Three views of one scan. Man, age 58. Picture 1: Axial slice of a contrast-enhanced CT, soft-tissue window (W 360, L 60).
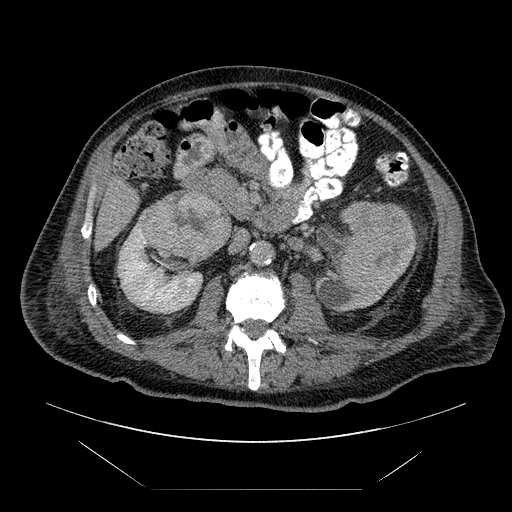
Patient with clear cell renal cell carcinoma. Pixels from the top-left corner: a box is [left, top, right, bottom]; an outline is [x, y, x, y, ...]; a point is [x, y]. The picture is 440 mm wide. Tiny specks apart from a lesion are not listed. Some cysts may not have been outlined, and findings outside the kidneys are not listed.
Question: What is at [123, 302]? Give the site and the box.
Answer: Outer part of the cyst in the right kidney, 11 × 5 mm; box [119, 300, 131, 307].
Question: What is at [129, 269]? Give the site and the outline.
Answer: Right kidney; outline [137, 221, 145, 240, 155, 250, 180, 258, 182, 262, 199, 263, 194, 269, 202, 273, 202, 284, 190, 305, 170, 313, 154, 313, 132, 305, 120, 288, 116, 273, 118, 252].
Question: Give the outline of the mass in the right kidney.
Answer: Outline [174, 191, 200, 192, 218, 202, 228, 213, 231, 222, 230, 234, 226, 243, 211, 256, 200, 262, 192, 263, 184, 257, 175, 257, 156, 250, 147, 243, 138, 220, 141, 211], 81 × 62 mm, about 90 HU.
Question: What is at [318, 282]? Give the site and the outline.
Answer: Left kidney (part 1 of 4); outline [335, 269, 337, 273, 333, 277, 323, 279, 316, 291, 315, 286, 319, 278, 325, 275, 328, 271, 334, 271].
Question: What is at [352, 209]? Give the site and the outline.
Answer: Left kidney (part 2 of 4); outline [365, 201, 377, 203, 373, 210, 367, 213, 366, 215, 359, 217, 349, 226, 346, 223, 342, 222, 340, 219, 340, 212, 351, 203].
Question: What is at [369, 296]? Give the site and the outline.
Answer: Left kidney (part 3 of 4), about 95 HU; outline [388, 288, 372, 305, 346, 311, 335, 310, 347, 304, 354, 292].
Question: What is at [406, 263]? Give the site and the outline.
Answer: Left kidney (part 4 of 4); outline [412, 226, 415, 241, 414, 254, 404, 272, 395, 281, 400, 272, 398, 269, 407, 233].
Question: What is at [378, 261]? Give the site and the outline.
Answer: Left renal cyst or adjoining cysts, 109 × 63 mm; outline [378, 203, 395, 203, 401, 205, 408, 213, 411, 224, 406, 233, 397, 269, 399, 272, 394, 283, 389, 287, 354, 292, 347, 304, 336, 309, 326, 307, 319, 300, 317, 293, 323, 279, 333, 278, 337, 273, 331, 256, 333, 240, 349, 233, 349, 226, 359, 217, 374, 210].
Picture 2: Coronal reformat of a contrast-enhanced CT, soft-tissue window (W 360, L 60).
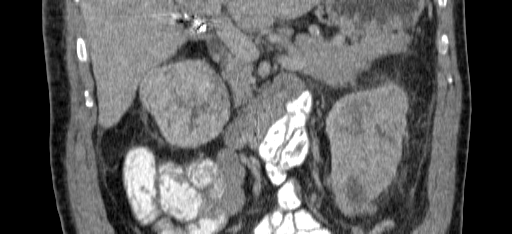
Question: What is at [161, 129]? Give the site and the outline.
Answer: Right kidney; outline [155, 119, 161, 127, 162, 133, 167, 140, 162, 135].
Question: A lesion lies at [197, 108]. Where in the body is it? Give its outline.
Answer: Mass in the right kidney, 83 mm in long axis, mean 90 HU; outline [183, 59, 203, 59, 221, 77, 229, 97, 229, 118, 216, 137, 196, 147, 178, 147, 168, 142, 158, 121, 143, 106, 140, 99, 141, 80, 150, 70].
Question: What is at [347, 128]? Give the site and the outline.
Answer: Left kidney, averaging 80 HU; outline [387, 80, 399, 85, 397, 86, 392, 83, 386, 83, 378, 88, 369, 91, 365, 102, 362, 105, 364, 107, 361, 113, 365, 115, 365, 118, 368, 117, 372, 121, 377, 124, 377, 128, 373, 130, 363, 130, 355, 134, 331, 151, 330, 141, 326, 132, 326, 118, 334, 103, 346, 94, 380, 86, 382, 82].
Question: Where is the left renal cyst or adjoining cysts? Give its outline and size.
Answer: Outline [392, 84, 403, 89, 408, 97, 407, 132, 402, 136, 401, 158, 395, 177, 387, 190, 374, 199, 376, 209, 373, 214, 347, 216, 336, 205, 333, 192, 326, 184, 326, 177, 332, 167, 332, 152, 351, 136, 377, 128, 377, 124, 368, 117, 365, 118, 366, 115, 362, 112, 364, 107, 362, 105, 366, 100, 369, 91], 120 mm in long axis.
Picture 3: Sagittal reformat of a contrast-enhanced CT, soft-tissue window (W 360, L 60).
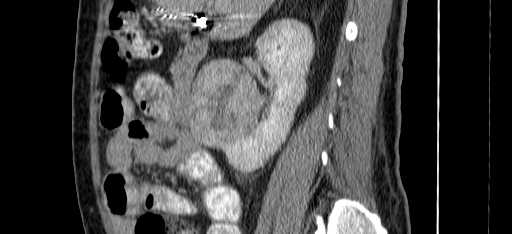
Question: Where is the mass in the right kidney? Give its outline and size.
Answer: Outline [229, 58, 246, 68, 255, 80, 263, 101, 254, 123, 241, 139, 222, 147, 209, 147, 195, 140, 190, 130, 192, 85, 205, 63, 211, 59], 79 mm in long axis, about 80 HU.
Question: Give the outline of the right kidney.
Answer: Outline [284, 17, 297, 19, 308, 26, 314, 43, 305, 80, 304, 98, 279, 149, 263, 167, 252, 172, 239, 172, 230, 165, 221, 149, 241, 139, 254, 123, 263, 106, 262, 94, 265, 90, 245, 66, 254, 56, 254, 44, 257, 38, 272, 21].
Over the whole scan the mass in the right kidney measures 81 × 62 × 78 mm (long axis, short axis, height), about 180 mL.